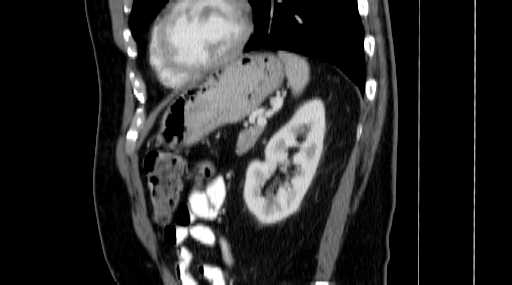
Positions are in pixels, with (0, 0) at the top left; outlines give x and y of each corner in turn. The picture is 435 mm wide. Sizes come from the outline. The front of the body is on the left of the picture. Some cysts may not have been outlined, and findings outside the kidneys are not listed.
FINDINGS: The left kidney is seen; <outline>317 97 324 106 325 130 320 160 311 184 295 213 278 222 265 225 251 213 244 199 247 167 250 162 264 160 265 150 270 139 287 122 299 106</outline>.
Sagittal reformat of a contrast-enhanced CT, soft-tissue window (W 400, L 90).